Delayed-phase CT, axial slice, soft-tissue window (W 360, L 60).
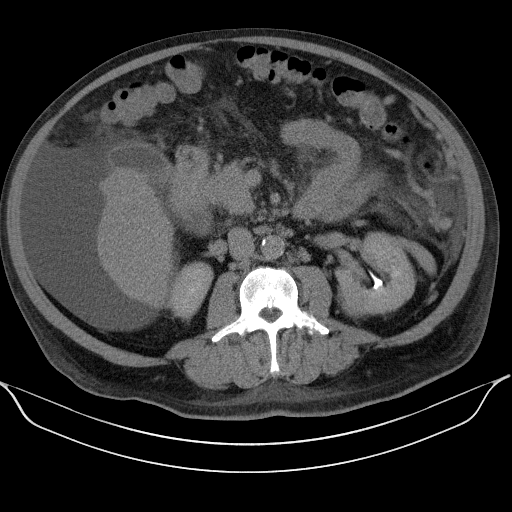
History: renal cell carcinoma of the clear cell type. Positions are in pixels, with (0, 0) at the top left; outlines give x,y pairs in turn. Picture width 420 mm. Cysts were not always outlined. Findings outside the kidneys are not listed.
The picture shows the right kidney, 52 × 31 mm, about 70 HU; outline (187,262,206,262,211,267,213,278,197,313,190,319,182,320,173,316,166,306,173,277,176,270). The edge of the left renal mass is seen (30 × 23 mm); outline (357,289,363,291,366,296,366,314,356,318,346,315,336,300,338,290). The left kidney is seen (70 × 66 mm, averaging 70 HU); outline (371,231,382,231,398,237,415,273,416,281,410,299,396,310,385,314,367,314,367,297,362,291,337,289,334,272,340,260,348,252,357,258,357,252,352,249).